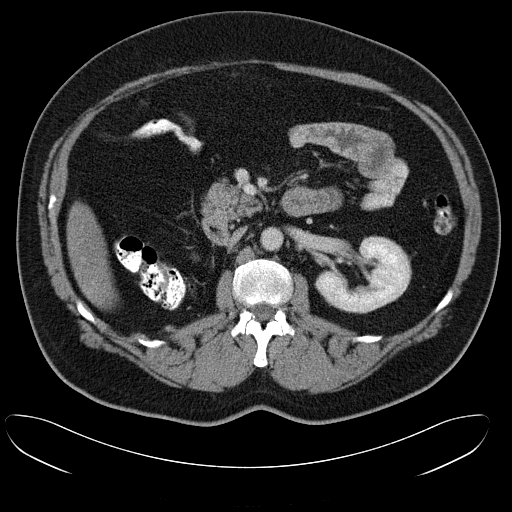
Picture 1: Axial slice of a contrast-enhanced CT (venous phase), soft-tissue window (W 400, L 50).
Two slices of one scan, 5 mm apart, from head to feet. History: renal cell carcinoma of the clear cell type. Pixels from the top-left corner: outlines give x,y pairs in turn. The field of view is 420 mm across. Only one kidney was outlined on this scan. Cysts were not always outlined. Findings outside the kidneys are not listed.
The left kidney is seen (81 × 58 mm); outline (370,236,395,241,407,255,411,272,406,289,396,300,366,313,355,313,327,303,317,290,315,282,318,275,334,264,345,277,349,288,367,285,367,281,354,262,348,264,342,261,349,253,357,251,361,240).
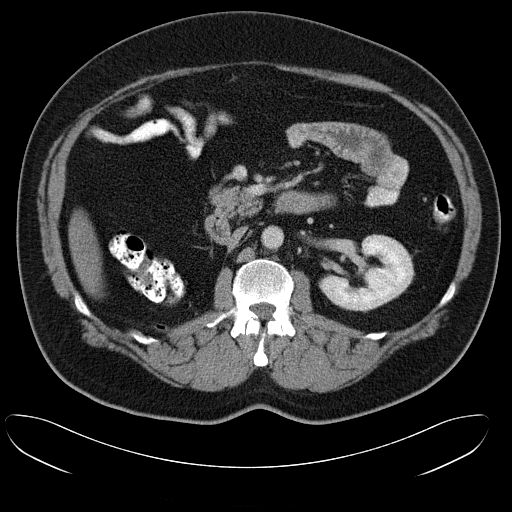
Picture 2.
Left kidney: outline (376,234,398,240,410,255,413,275,405,290,375,308,361,311,349,310,333,303,321,291,319,283,327,274,340,275,334,270,336,266,347,273,350,285,364,285,361,276,356,273,358,266,349,257,355,252,362,255,359,250,365,237).